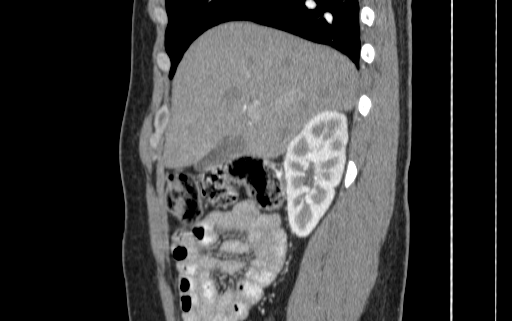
Sagittal reformat of a contrast-enhanced CT (arterial phase), soft-tissue window (W 400, L 40).
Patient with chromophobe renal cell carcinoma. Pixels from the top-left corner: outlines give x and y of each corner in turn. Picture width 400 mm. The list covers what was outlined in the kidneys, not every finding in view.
- Right kidney: 10.4 × 4.7 cm; <outline>322 111 338 111 346 115 347 120 346 159 343 172 334 188 332 200 307 236 298 237 292 232 287 213 283 162 287 147 313 116</outline>